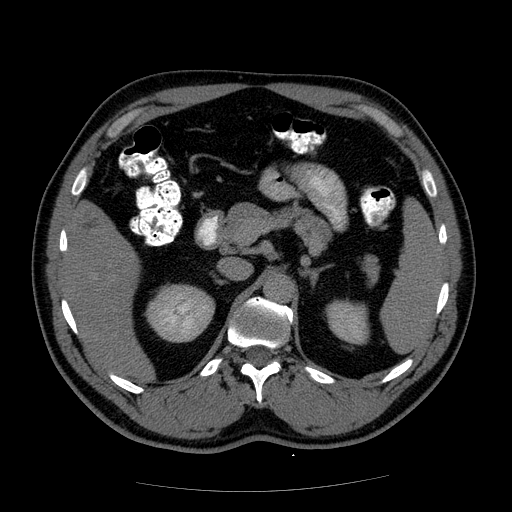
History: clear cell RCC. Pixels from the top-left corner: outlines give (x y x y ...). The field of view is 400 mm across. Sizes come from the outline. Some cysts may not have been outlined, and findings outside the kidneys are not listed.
The picture shows the right kidney, 5.7 × 4.8 cm, about 135 HU; outline (166 283 196 286 214 300 215 308 210 322 191 341 177 343 162 339 147 322 144 314 148 302 158 287). The left kidney is seen (4.5 × 3.4 cm, mean 115 HU); outline (335 299 364 302 368 311 370 330 368 343 353 345 337 338 330 330 326 321 326 303).
Delayed-phase CT, axial slice, soft-tissue window (W 450, L 110).